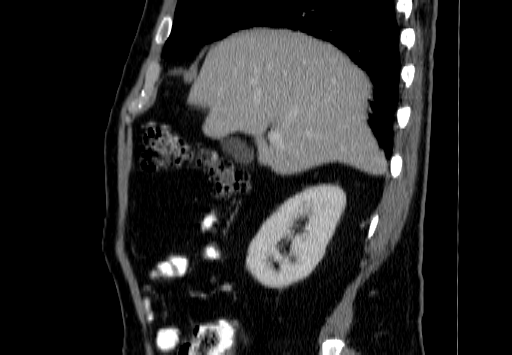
TECHNIQUE: Sagittal reformat of a venous-phase CT, soft-tissue window.
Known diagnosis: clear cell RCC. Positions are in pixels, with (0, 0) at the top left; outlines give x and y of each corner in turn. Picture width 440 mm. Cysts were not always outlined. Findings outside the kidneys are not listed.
FINDINGS: Right kidney: 110 mm in long axis; <outline>318 183 339 184 346 193 346 205 321 260 306 278 287 287 265 287 251 275 246 266 249 244 259 226 279 204 307 186</outline>.